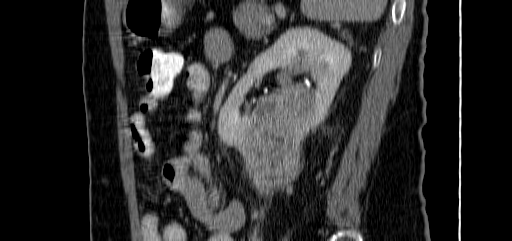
Delayed-phase CT, sagittal reformat, soft-tissue window (W 450, L 110).
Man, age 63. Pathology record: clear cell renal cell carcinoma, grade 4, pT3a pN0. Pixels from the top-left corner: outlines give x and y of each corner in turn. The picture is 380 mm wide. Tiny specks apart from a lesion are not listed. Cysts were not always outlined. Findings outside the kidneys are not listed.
The picture shows a left renal mass (part 1 of 2), 87 × 53 mm, averaging 100 HU; <outline>301 85 315 93 318 124 310 130 302 144 301 166 295 179 272 193 261 195 245 171 241 154 234 147 237 130 241 122 253 115 263 97 281 87</outline>. A left renal mass (part 2 of 2) is seen (23 × 13 mm); <outline>299 49 303 49 310 51 313 57 321 63 322 68 321 70 304 70 296 58 297 51</outline>. The picture shows the left kidney, <outline>295 26 311 26 350 48 352 56 351 66 340 81 322 121 316 122 317 98 314 91 304 88 301 84 281 86 261 98 253 115 240 123 232 145 227 145 220 140 217 130 217 117 228 93 246 72 254 58 283 32</outline>.